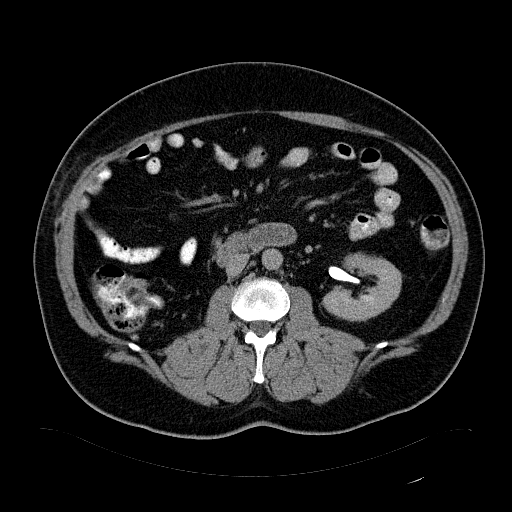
Contrast-enhanced CT (delayed phase), axial slice, soft-tissue window (W 360, L 60).
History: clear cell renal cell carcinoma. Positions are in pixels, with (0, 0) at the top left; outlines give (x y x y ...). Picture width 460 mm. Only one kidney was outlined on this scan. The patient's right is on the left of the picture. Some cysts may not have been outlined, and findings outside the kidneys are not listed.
The left kidney is seen (77 mm in long axis, mean 95 HU); outline (359 252 390 262 401 273 401 287 396 299 386 310 365 320 343 319 326 310 322 299 334 286 351 290 354 298 362 286 376 285 375 276 361 276 356 269 352 275 360 280 359 284 337 280 345 270 342 264 346 256).